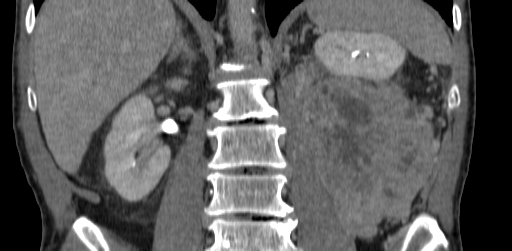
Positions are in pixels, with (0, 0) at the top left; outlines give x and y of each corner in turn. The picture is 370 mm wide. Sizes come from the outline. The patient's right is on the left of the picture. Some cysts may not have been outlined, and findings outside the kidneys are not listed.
[{"finding": "right kidney (part 1 of 2)", "details": "8.6 cm in long axis", "outline": "<outline>155 87 158 89 153 98 159 107 158 136 169 147 169 162 156 186 137 202 129 202 119 196 105 176 104 142 113 116 132 95</outline>"}, {"finding": "right kidney (part 2 of 2)", "details": "1.6 × 1.0 cm", "outline": "<outline>169 78 180 78 184 81 184 86 182 89 178 90 177 91 172 91 170 89 165 89 164 87 164 84 165 80</outline>"}, {"finding": "left renal mass", "details": "13.6 × 9.2 cm", "outline": "<outline>303 62 318 64 319 67 313 68 321 74 359 76 370 80 393 80 400 85 408 98 426 111 433 123 437 143 436 160 428 182 421 187 412 199 410 213 399 219 382 220 375 234 367 238 349 233 342 227 338 209 314 170 314 156 304 136 302 116 287 100 282 87 284 75 291 73 298 64</outline>"}, {"finding": "left kidney", "details": "6.8 × 3.4 cm", "outline": "<outline>342 29 382 33 399 42 406 55 390 79 370 79 329 72 317 58 313 47 322 33</outline>"}]
Tissue diagnosis of the left renal mass: clear cell RCC.
Delayed-phase CT, coronal reformat, soft-tissue window (W 450, L 110).